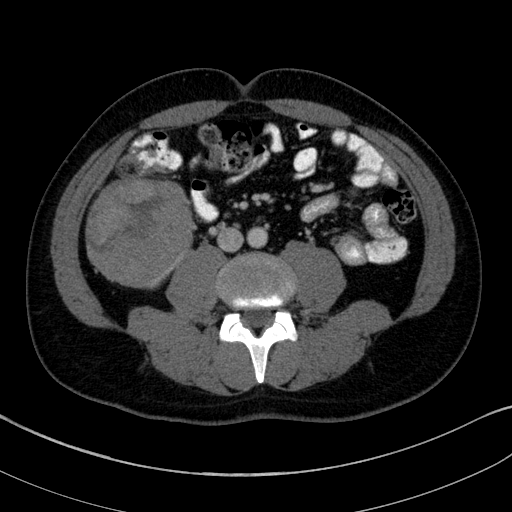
Venous-phase CT, axial slice, soft-tissue window (W 450, L 110), mean of 3 thin slices.
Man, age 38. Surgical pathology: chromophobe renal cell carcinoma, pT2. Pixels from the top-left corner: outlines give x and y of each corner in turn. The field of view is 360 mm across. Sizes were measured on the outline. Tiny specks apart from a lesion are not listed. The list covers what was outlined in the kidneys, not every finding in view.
The picture shows a right renal mass, 84 × 75 mm, mean 70 HU; <outline>145 178 173 181 189 200 195 227 190 247 167 276 146 288 110 281 95 269 86 253 85 227 88 211 101 189 115 180</outline>. Right kidney: <outline>164 277 165 277 158 286 153 288 147 288 156 282 158 281 159 280</outline>.